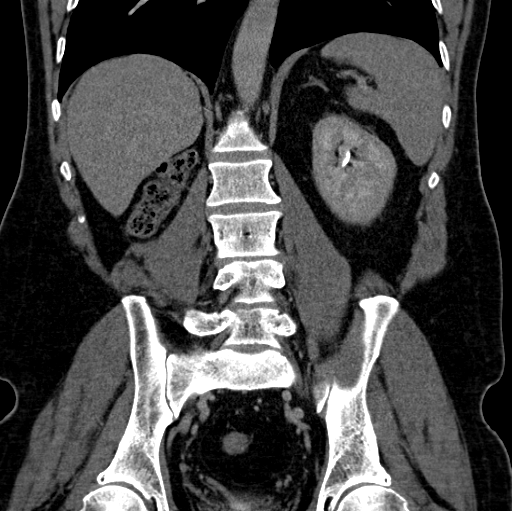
TECHNIQUE: Coronal reformat of a contrast-enhanced CT (delayed phase), soft-tissue window (W 450, L 110).
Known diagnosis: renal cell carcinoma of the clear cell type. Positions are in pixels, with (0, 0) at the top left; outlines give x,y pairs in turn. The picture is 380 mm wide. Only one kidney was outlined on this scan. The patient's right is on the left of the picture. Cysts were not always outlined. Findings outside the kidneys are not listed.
FINDINGS: The left kidney is seen (8.8 × 6.2 cm); outline (327,113,345,114,362,125,385,143,394,157,396,170,392,188,379,214,368,223,361,224,341,219,331,210,317,189,312,173,312,129).